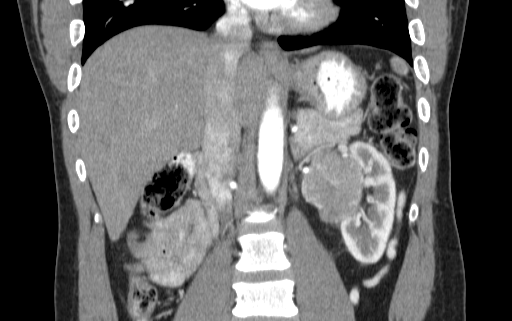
Contrast-enhanced CT (arterial phase), coronal reformat, soft-tissue window.
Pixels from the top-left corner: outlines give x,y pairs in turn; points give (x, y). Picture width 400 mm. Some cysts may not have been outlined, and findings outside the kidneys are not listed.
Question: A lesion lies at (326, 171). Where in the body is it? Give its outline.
Answer: Mass in the left kidney, 61 × 50 mm; outline (320,148,332,148,342,156,352,157,358,160,362,169,361,196,355,214,338,223,323,222,317,207,306,202,301,191,302,175,307,172,315,151).
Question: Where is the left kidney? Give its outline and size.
Answer: Outline (356,141,371,143,385,156,391,166,396,185,396,205,391,233,382,256,372,264,361,264,351,256,343,241,338,224,355,215,362,196,363,170,358,161,352,156,342,156,338,150), 98 × 45 mm.
Pathology of the mass in the left kidney: chromophobe RCC.